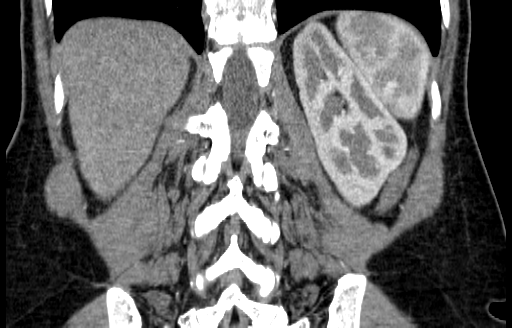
Coronal reformat of an arterial-phase CT, soft-tissue window.
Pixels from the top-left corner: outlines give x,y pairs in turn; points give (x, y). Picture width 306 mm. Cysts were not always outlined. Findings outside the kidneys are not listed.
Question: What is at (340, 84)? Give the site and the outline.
Answer: Left kidney; outline (307,21,318,21,324,25,358,69,371,93,398,123,405,136,407,145,402,162,390,172,373,200,363,206,352,206,346,202,327,174,316,152,314,136,300,101,292,45).